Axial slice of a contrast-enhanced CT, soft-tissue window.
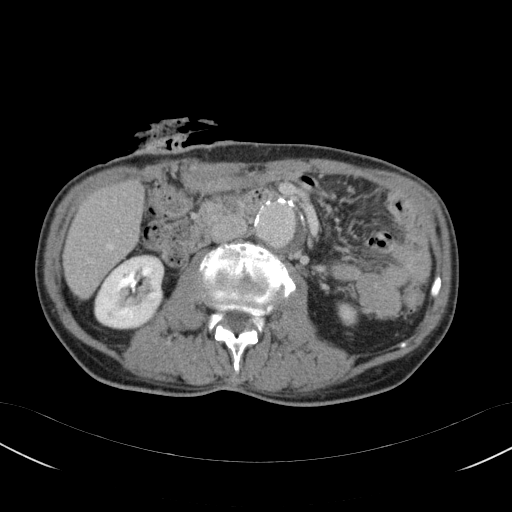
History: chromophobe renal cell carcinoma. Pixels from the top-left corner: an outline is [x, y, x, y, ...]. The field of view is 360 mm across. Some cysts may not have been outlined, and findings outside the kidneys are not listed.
The right kidney is seen (6.2 cm in long axis); outline [150, 255, 158, 257, 164, 269, 162, 298, 153, 316, 133, 329, 115, 329, 99, 323, 94, 314, 94, 303, 104, 279, 120, 263, 131, 257]. The left kidney is seen (1.9 cm in long axis); outline [346, 302, 355, 307, 357, 313, 357, 320, 355, 324, 348, 325, 341, 322, 337, 313, 337, 303].